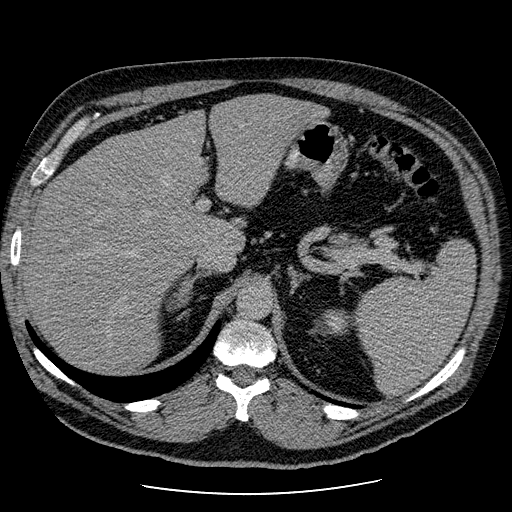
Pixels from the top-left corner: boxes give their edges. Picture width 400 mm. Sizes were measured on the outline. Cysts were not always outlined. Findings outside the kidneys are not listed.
The picture shows the left kidney, 24 × 22 mm, averaging 65 HU; box (left=323, top=309, right=348, bottom=334).
Delayed-phase CT, axial slice, soft-tissue window (W 360, L 60).